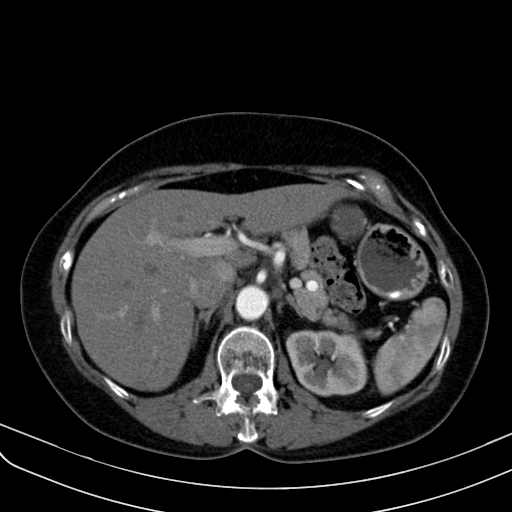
Picture 1: Axial slice of a contrast-enhanced CT (arterial phase), soft-tissue window.
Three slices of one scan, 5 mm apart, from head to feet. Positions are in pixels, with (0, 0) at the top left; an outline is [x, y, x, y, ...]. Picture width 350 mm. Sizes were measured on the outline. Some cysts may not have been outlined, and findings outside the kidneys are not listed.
The picture shows the left kidney, 6.2 cm in long axis; outline [305, 329, 329, 330, 353, 336, 360, 344, 368, 372, 364, 386, 357, 392, 345, 395, 325, 396, 308, 390, 298, 381, 288, 356, 287, 336, 292, 332].
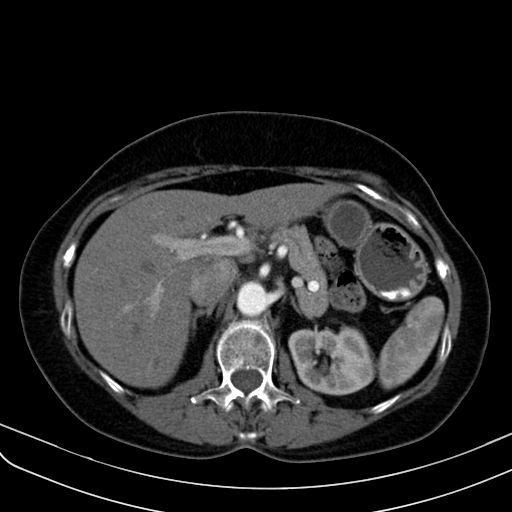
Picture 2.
Left kidney: 6.5 × 5.0 cm; outline [346, 326, 361, 331, 370, 348, 374, 365, 374, 376, 369, 384, 352, 393, 338, 395, 315, 391, 299, 379, 288, 347, 288, 338, 292, 332, 302, 329, 326, 328, 337, 332].
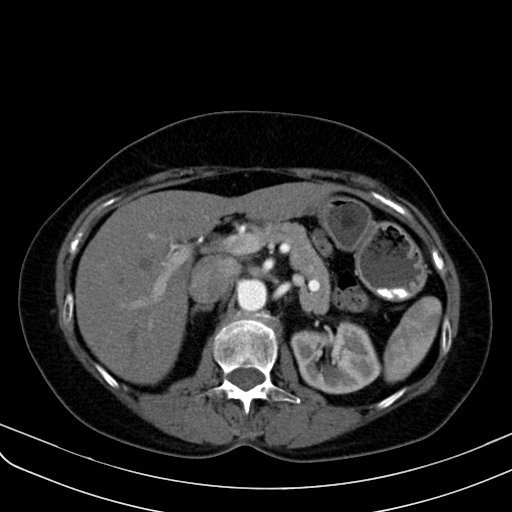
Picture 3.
Left kidney: 6.5 cm in long axis; outline [341, 321, 350, 321, 368, 333, 380, 362, 380, 374, 371, 383, 347, 393, 328, 393, 309, 385, 299, 372, 291, 346, 292, 336, 302, 330, 319, 332, 328, 328, 335, 332].